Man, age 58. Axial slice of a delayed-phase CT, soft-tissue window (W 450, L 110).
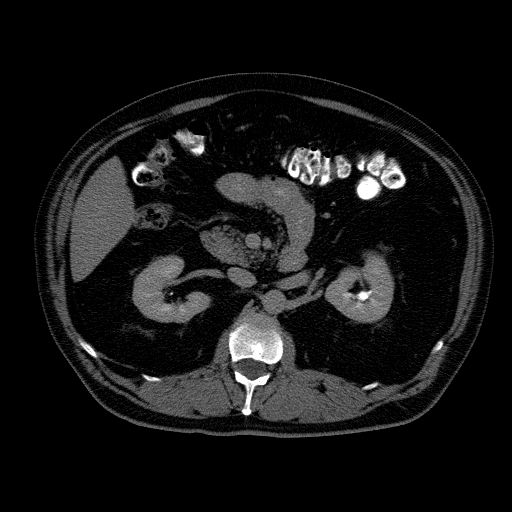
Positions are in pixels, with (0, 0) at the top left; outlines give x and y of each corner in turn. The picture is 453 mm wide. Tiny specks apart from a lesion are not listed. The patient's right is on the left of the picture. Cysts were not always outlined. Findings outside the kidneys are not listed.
FINDINGS:
1. The picture shows the right kidney, <outline>174 255 183 260 183 268 177 277 186 279 164 288 166 302 179 299 185 302 189 293 201 292 210 298 208 308 186 322 161 322 145 317 134 304 132 291 137 275 155 259</outline>.
2. Left kidney: 6.5 × 6.0 cm; <outline>373 252 383 256 393 282 390 308 380 319 374 322 357 322 325 299 325 290 342 270 349 266 363 266 364 253</outline>.